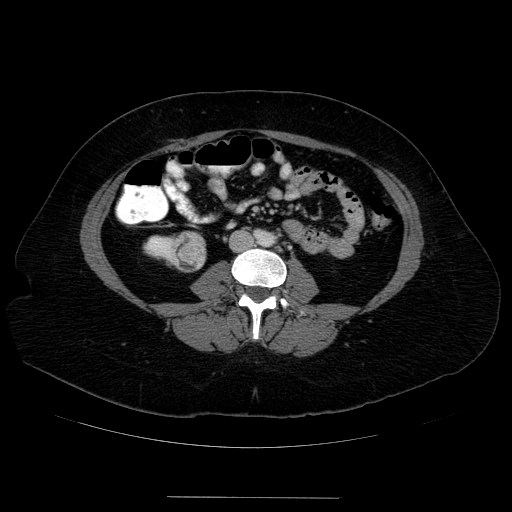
Picture 1: Axial slice of a contrast-enhanced CT, soft-tissue window (W 450, L 110).
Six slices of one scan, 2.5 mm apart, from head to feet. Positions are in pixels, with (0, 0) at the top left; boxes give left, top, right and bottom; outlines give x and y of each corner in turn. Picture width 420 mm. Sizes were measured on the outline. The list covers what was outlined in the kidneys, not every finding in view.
- Right kidney: 3.3 × 2.6 cm; <outline>154 235 177 235 170 249 170 259 175 267 167 265 163 260 157 260 146 255 142 248 143 243 149 236</outline>
- Region outlined for the tumor in the lower pole of the right kidney: <outline>183 231 194 231 199 233 205 242 206 259 201 268 192 272 183 272 177 270 171 258 171 248 177 235</outline>
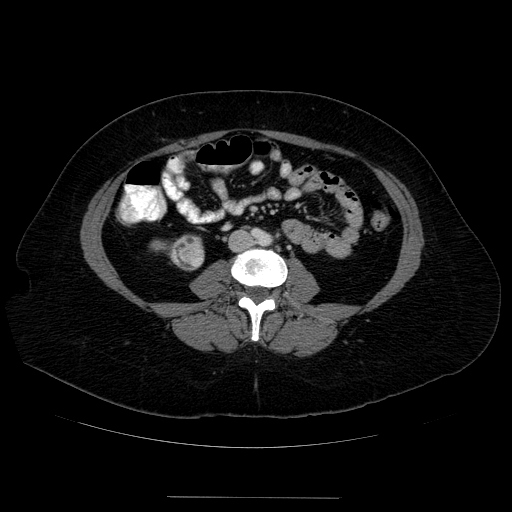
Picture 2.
- Right kidney: mean 55 HU; <outline>155 239 175 241 172 258 175 263 171 261 165 253 156 252 150 250 148 246 149 243</outline>
- Region outlined for the tumor in the lower pole of the right kidney: <outline>185 234 192 234 199 236 202 241 204 251 204 259 202 264 197 269 191 271 183 270 178 267 173 259 175 243 178 238</outline>
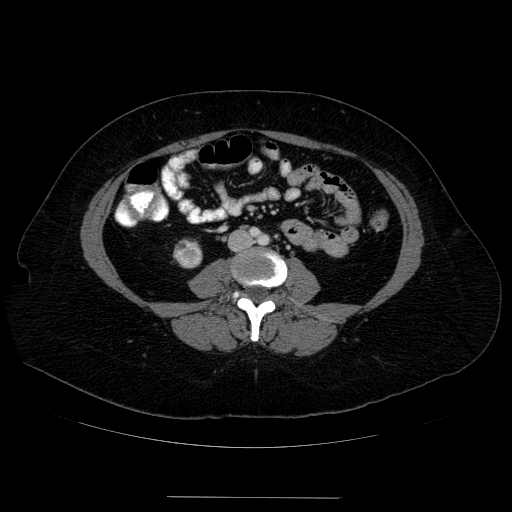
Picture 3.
- Region outlined for the tumor in the lower pole of the right kidney: <outline>187 238 197 241 202 255 201 260 197 266 189 268 180 266 174 256 175 247 177 242</outline>
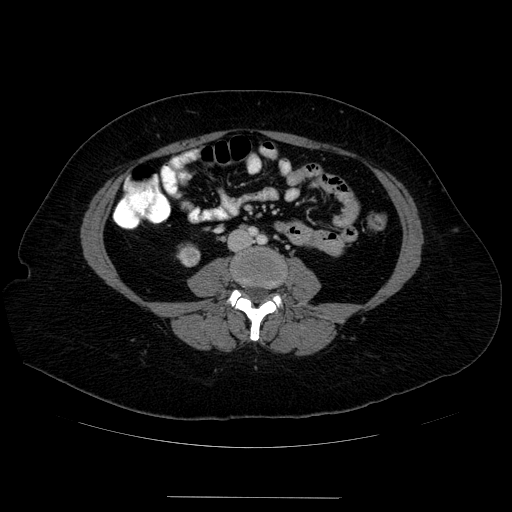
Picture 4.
- Edge of the region outlined for the tumor in the lower pole of the right kidney: <outline>185 248 196 248 199 252 199 261 197 263 185 265 180 260 180 252</outline>
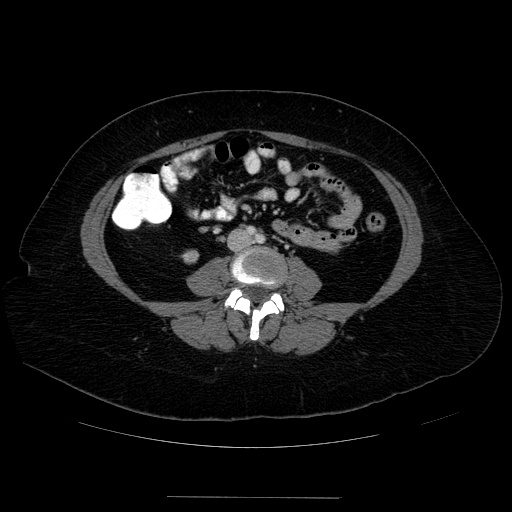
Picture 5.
- Edge of the region outlined for the tumor in the lower pole of the right kidney: <outline>187 250 195 250 197 251 197 260 194 262 187 263 182 259 182 254</outline>
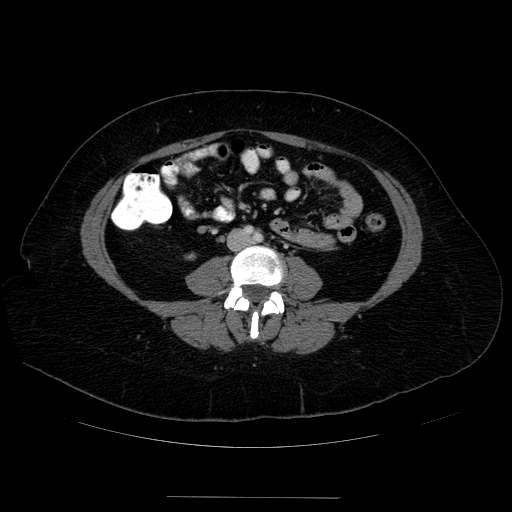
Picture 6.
- Outer part of the region outlined for the tumor in the lower pole of the right kidney: <box>185 252 196 260</box>
Tissue diagnosis of the tumor in the lower pole of the right kidney: renal cell carcinoma of the clear cell type.